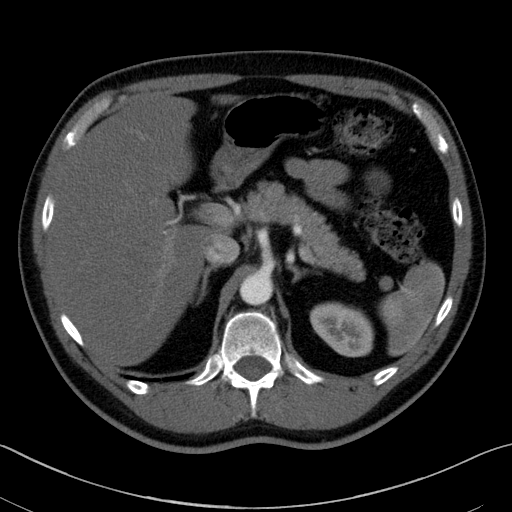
Picture 1: Axial slice of a contrast-enhanced CT, soft-tissue window (W 450, L 110).
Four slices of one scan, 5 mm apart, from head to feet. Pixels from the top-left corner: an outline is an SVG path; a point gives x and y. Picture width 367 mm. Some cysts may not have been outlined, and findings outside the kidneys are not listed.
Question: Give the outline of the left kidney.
Answer: Outline M335 301L361 310L370 321L374 334L370 351L355 357L336 353L314 331L310 320L311 310L319 303Z, 52 mm in long axis.
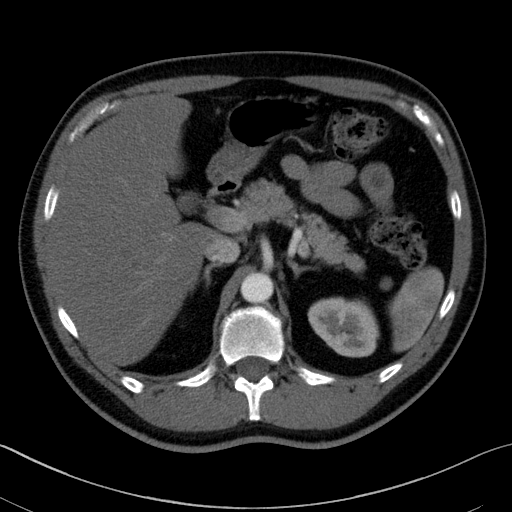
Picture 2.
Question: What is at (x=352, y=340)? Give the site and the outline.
Answer: Left kidney, 56 × 42 mm; outline M335 296L365 300L378 325L379 335L374 352L360 357L344 356L334 352L315 334L309 322L308 312L312 303Z.
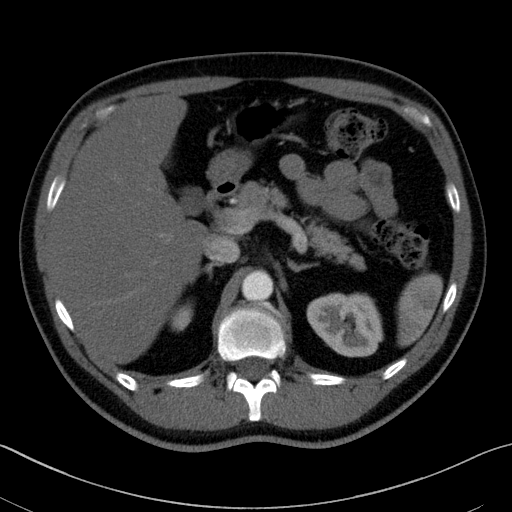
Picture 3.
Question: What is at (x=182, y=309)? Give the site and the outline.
Answer: Right kidney, 24 × 14 mm; outline M187 301L190 302L193 307V316L183 331H174L169 324V320L180 304Z.
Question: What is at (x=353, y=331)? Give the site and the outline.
Answer: Left kidney, 59 × 47 mm; outline M331 293H361L373 299L382 330V339L375 353L350 357L334 351L316 335L309 323L307 309L309 303Z.
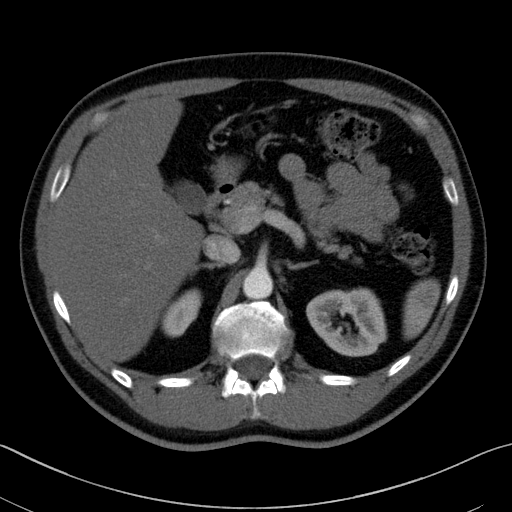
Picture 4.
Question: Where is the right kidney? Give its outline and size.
Answer: Outline M198 289L202 299L197 317L180 336L170 337L164 335L161 329V321L169 304L186 290Z, 41 mm in long axis.
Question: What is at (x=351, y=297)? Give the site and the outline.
Answer: Left kidney, 62 mm in long axis; outline M365 288L374 292L380 302L386 338L374 353L362 356L342 355L315 333L307 317V304L326 291Z.